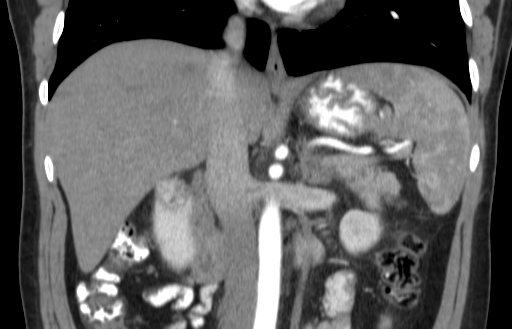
Contrast-enhanced CT (arterial phase), coronal reformat, soft-tissue window (W 400, L 40).
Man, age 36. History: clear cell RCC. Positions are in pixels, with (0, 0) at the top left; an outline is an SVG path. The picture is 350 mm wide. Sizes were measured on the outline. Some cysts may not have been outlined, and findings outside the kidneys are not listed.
- Tumor in the right kidney: 2.6 × 2.5 cm, averaging 90 HU; outline M174 175H178L187 184L190 194V201L188 205L178 211H169L163 208L156 202L155 187L158 181Z
- Right kidney: 5.2 × 2.9 cm, mean 140 HU; outline M155 200L170 212H179L191 203L189 223L194 252L185 268L180 271L170 268L163 259L152 229Z
- Left kidney: 4.2 cm in long axis, mean 130 HU; outline M370 194L376 206L373 211L380 219L381 233L376 242L364 251L351 252L341 242L340 222L351 209L369 211L364 195Z